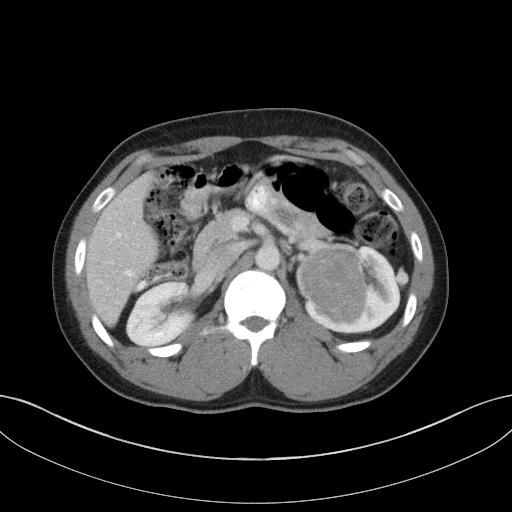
Axial slice of a contrast-enhanced CT (venous phase), soft-tissue window (W 400, L 50).
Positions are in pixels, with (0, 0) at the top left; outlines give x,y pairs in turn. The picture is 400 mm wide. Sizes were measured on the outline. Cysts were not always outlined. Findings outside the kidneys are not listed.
[{"finding": "right kidney", "details": "62 × 44 mm", "outline": "(169,281,184,282,188,288,187,307,194,314,193,322,168,343,155,346,134,344,127,334,126,325,135,301,157,284)"}, {"finding": "mass in the left kidney", "details": "63 mm in long axis, about 80 HU", "outline": "(327,244,345,245,357,252,366,288,366,299,359,316,344,321,323,313,301,295,298,285,297,270,306,255)"}, {"finding": "left kidney", "outline": "(346,245,356,248,367,246,386,256,393,267,400,298,396,312,366,332,344,333,331,330,314,321,304,305,303,297,332,318,346,322,359,317,366,303,367,287,358,253)"}]
Tissue diagnosis of the mass in the left kidney: chromophobe renal cell carcinoma.